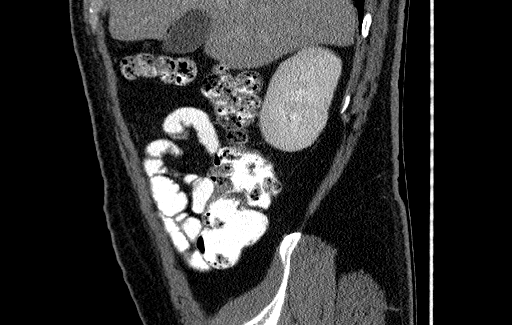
Delayed-phase CT, sagittal reformat, soft-tissue window (W 450, L 110).
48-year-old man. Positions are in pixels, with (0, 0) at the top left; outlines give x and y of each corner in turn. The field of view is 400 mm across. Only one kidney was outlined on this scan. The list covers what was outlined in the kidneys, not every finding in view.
- Right kidney: 88 × 52 mm; <outline>317 46 329 50 340 60 341 68 323 128 315 141 302 149 278 149 265 140 259 124 259 114 273 75 281 62 305 47</outline>